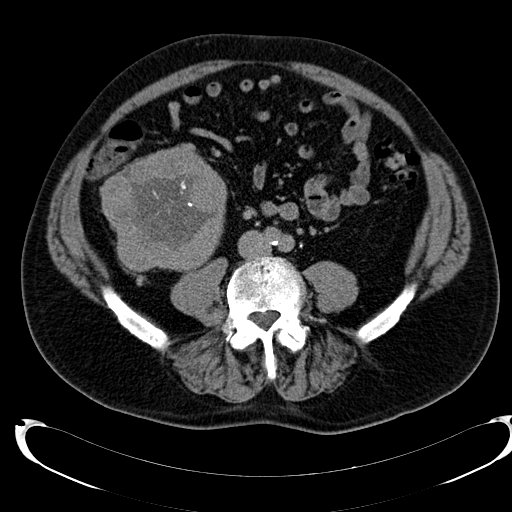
TECHNIQUE: Delayed-phase CT, axial slice, soft-tissue window (W 360, L 60).
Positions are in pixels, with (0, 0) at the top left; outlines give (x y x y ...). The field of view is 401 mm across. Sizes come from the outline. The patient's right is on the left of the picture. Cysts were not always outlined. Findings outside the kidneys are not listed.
FINDINGS: A tumor in the right kidney is seen (109 × 102 mm); outline (191 144 225 184 223 230 218 244 209 259 191 269 180 271 155 266 137 271 126 267 118 257 117 234 102 213 100 188 107 177 136 159 158 150).
IMPRESSION: The tumor in the right kidney proved to be renal cell carcinoma of the clear cell type.